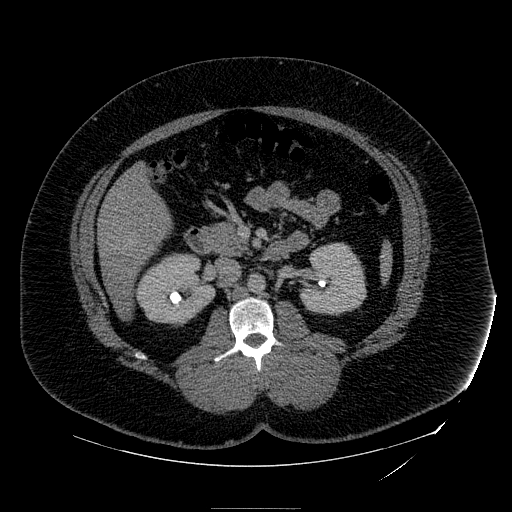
Contrast-enhanced CT, axial slice, soft-tissue window (W 400, L 90).
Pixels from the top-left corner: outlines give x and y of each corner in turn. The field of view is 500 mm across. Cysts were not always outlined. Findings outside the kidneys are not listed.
| Finding | Details | Position |
|---|---|---|
| Right kidney | 78 × 67 mm, averaging 120 HU | <outline>174 253 193 254 199 258 200 269 197 273 205 274 215 291 213 300 196 316 181 325 148 319 136 298 138 282 145 270 163 257</outline> |
| Left kidney | 75 × 68 mm, mean 120 HU | <outline>342 242 351 247 362 265 365 299 359 307 337 315 312 312 304 307 299 290 302 286 300 281 303 271 311 266 310 254 317 247</outline> |